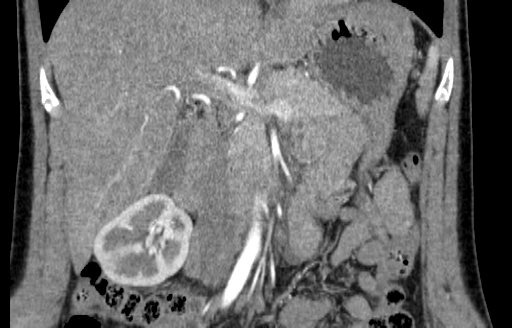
TECHNIQUE: Coronal reformat of a contrast-enhanced CT (arterial phase), soft-tissue window (W 350, L 50).
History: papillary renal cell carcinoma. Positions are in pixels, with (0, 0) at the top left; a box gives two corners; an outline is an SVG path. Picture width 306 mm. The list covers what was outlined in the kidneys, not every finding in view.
FINDINGS:
1. Outer part of the right renal mass: 0.7 cm in long axis; box x1=113 y1=253 x2=123 y2=262.
2. The right kidney is seen (6.3 cm in long axis); outline M148 194H166L176 206L190 215L192 221L185 262L174 275L152 287H134L113 283L104 276L94 256L95 236L109 219Z.